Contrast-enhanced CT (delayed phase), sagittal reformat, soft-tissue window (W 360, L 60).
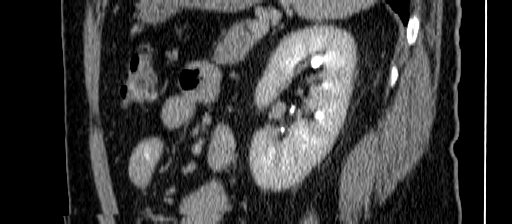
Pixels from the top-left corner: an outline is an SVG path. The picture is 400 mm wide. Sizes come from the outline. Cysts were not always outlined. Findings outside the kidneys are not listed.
FINDINGS: Left kidney: 141 mm in long axis; outline M324 23L339 26L352 36L357 55L344 124L331 149L299 184L278 191L261 188L253 178L249 151L254 132L268 123L270 109L268 105L261 110L255 104L257 83L284 36L305 26Z.